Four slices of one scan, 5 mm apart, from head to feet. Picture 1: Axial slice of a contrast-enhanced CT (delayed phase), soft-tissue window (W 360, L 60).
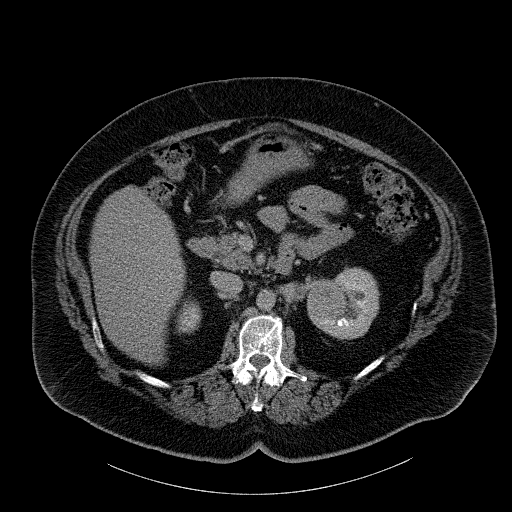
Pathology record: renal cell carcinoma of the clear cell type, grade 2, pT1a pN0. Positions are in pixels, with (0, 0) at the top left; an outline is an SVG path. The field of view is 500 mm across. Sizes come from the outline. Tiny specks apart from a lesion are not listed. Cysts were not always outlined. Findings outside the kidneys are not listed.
Right kidney: 3.5 × 2.5 cm, averaging 50 HU; outline M187 299L196 300L201 312L199 326L194 330L193 332L189 333L178 332L176 328V323L175 321L178 311L184 301Z. The picture shows a tumor in the upper pole of the left kidney, 4.2 × 4.0 cm, averaging 60 HU; outline M320 279L333 280L342 287L345 297V305L341 312L333 318L322 319L313 315L309 311L307 307V294L313 281Z. The picture shows the left kidney, mean 80 HU; outline M345 267H360L372 274L376 281L379 309L364 335L352 339H337L313 324L307 308L322 320L337 316L345 305L342 287L333 278Z.
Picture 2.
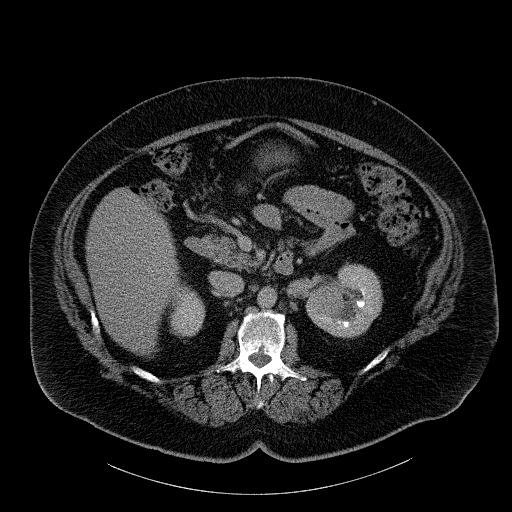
The picture shows the right kidney, 5.2 × 3.7 cm, about 70 HU; outline M180 284H184L198 293L203 302L205 314L202 326L196 335L182 337L170 332L168 318L174 290Z. Tumor in the upper pole of the left kidney: 3.6 × 3.1 cm, averaging 60 HU; outline M321 281L327 284H335L339 288L342 294V307L339 312L332 316L320 315L317 313L312 302L310 301V291Z. Left kidney: outline M346 263L361 264L373 270L379 279L383 300L381 310L365 332L347 338L332 335L317 326L307 315L306 304L309 295V301L320 316L331 317L339 312L343 306V295L339 287L335 283L320 281L327 277H336L337 270Z.
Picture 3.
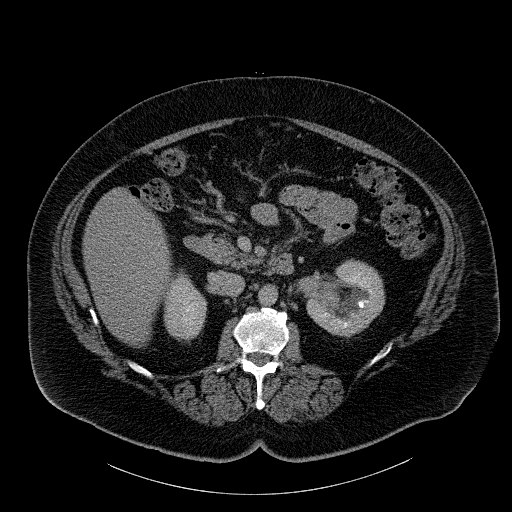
The picture shows the right kidney, 6.9 × 4.2 cm, averaging 85 HU; outline M182 270L206 301V315L202 328L195 337L187 340L177 339L170 335L164 324V297L171 280Z. Edge of the tumor in the upper pole of the left kidney: 2.5 cm in long axis; outline M322 287H332L337 293L339 297V301L337 307L334 309L327 310L323 309L320 306L317 300L316 294L320 288Z. The picture shows the left kidney, 8.1 cm in long axis; outline M352 259L362 261L377 271L382 279L385 301L379 314L361 332L348 337L333 335L308 314L306 307L308 293L326 275L335 276L336 267Z.
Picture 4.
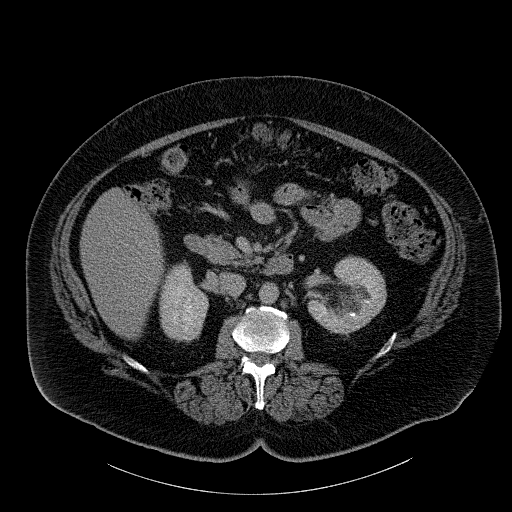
The picture shows the right kidney, 7.9 cm in long axis, mean 90 HU; outline M184 262L190 267L194 284L200 285L208 301L200 334L188 342L171 339L164 334L158 302L169 268Z. The picture shows the left kidney, 8.1 × 6.7 cm; outline M351 255L368 260L379 270L385 282V303L378 314L365 326L346 335L330 332L313 319L307 308L310 300L307 294L311 290L324 294L332 291L328 302L331 306L337 302L335 285L319 284L326 275L335 279L333 269L336 263Z.